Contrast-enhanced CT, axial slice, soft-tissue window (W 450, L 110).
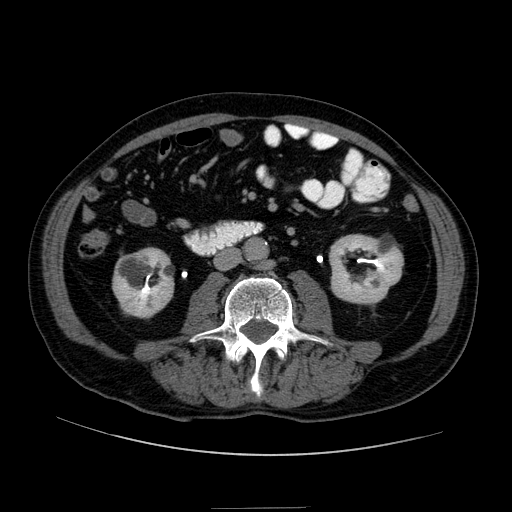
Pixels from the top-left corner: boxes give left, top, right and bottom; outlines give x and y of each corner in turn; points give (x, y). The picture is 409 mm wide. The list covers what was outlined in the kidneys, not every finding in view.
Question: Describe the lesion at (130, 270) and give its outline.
Answer: Cyst in the lower pole of the right kidney, 25 × 24 mm, mean 15 HU; <outline>130 257 133 257 137 260 142 260 148 267 148 270 142 278 141 283 136 286 131 286 125 278 120 276 118 272 118 268 121 261</outline>.
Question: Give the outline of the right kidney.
Answer: <outline>153 247 161 249 170 258 171 264 166 265 162 271 166 276 173 275 173 297 160 312 149 318 126 316 122 314 112 289 116 261 123 254</outline>, 61 × 54 mm.
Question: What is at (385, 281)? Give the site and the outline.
Answer: Left kidney, 65 mm in long axis, averaging 170 HU; <outline>361 234 377 238 376 250 379 254 389 252 396 243 403 254 404 264 400 279 390 287 384 299 374 304 358 304 339 299 331 291 329 251 335 240 346 235</outline>.
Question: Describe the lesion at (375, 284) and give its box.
Answer: Cyst in the lower pole of the left kidney, 7 × 6 mm; <box>371 279 379 287</box>.
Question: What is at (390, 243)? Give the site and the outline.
Answer: Left renal cyst, 18 × 13 mm, mean 20 HU; <outline>387 233 391 235 395 242 391 250 386 253 379 253 377 250 378 239 382 235</outline>.